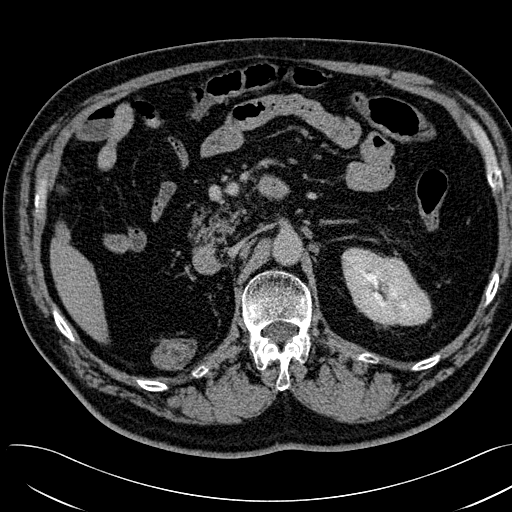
Axial slice of a delayed-phase CT, soft-tissue window.
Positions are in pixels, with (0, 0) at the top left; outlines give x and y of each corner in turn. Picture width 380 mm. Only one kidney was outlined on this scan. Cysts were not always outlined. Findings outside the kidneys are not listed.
[{"finding": "left kidney", "details": "80 mm in long axis", "outline": "<outline>358 248 399 258 426 293 432 308 430 317 419 324 384 325 364 315 355 305 344 277 342 256 344 252</outline>"}]